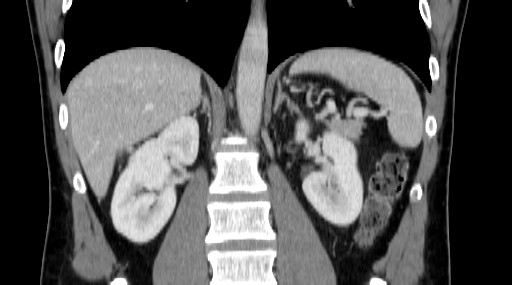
Contrast-enhanced CT, coronal reformat, soft-tissue window (W 360, L 60).
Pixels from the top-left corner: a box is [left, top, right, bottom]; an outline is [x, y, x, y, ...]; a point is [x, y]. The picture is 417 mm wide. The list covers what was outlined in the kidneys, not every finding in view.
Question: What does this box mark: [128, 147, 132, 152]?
Answer: Outer part of the region outlined for the tumor in the right kidney.
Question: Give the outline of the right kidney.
Answer: Outline [181, 116, 191, 116, 196, 120, 199, 130, 196, 158, 192, 164, 181, 169, 176, 178, 176, 204, 165, 226, 154, 238, 144, 244, 136, 244, 113, 226, 111, 200, 115, 184, 133, 147, 157, 137, 173, 120], about 160 HU.
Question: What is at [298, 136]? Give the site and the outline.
Answer: Left kidney (part 1 of 2), 20 mm in long axis; outline [298, 120, 306, 120, 308, 123, 309, 131, 306, 139, 300, 143, 296, 137, 296, 127].
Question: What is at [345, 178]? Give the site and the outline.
Answer: Left kidney (part 2 of 2), 79 × 49 mm, mean 160 HU; outline [325, 132, 343, 135, 354, 144, 356, 168, 362, 181, 360, 210, 353, 222, 345, 226, 337, 226, 324, 219, 310, 204, 302, 188, 303, 181, 310, 172, 330, 164, 330, 159, 317, 146].